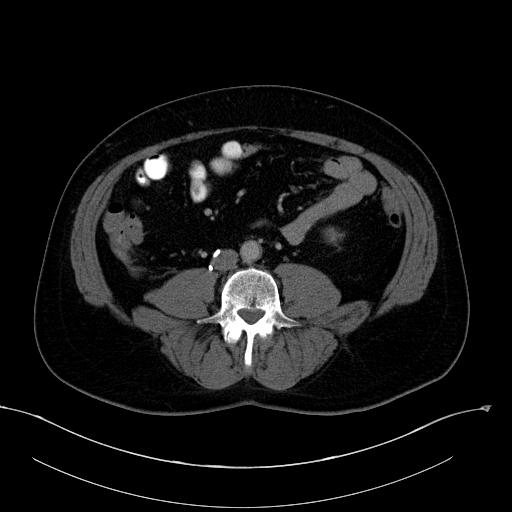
Contrast-enhanced CT (venous phase), axial slice, soft-tissue window (W 450, L 110).
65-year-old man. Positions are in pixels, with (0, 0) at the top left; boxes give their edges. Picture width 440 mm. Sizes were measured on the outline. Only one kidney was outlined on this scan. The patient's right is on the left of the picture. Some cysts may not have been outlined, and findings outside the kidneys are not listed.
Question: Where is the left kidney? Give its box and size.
Answer: Box (left=323, top=227, right=343, bottom=244), 18 × 15 mm, mean 25 HU.